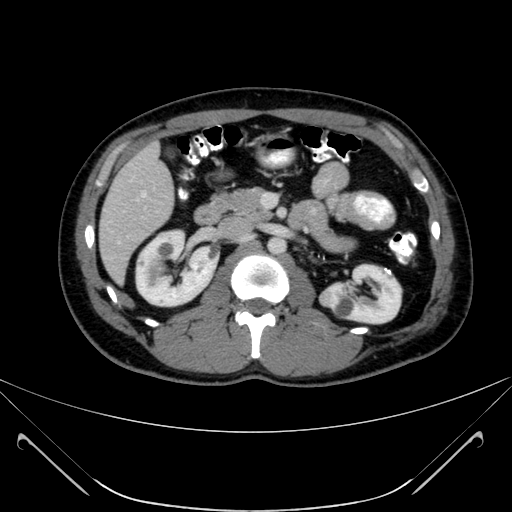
TECHNIQUE: Axial slice of a contrast-enhanced CT (venous phase), soft-tissue window (W 360, L 60).
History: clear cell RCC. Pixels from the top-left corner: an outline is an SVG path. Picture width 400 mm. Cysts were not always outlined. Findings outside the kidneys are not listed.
FINDINGS:
1. Edge of the right renal mass (part 1 of 2): 13 × 11 mm; outline M155 260H161L164 265V269L157 275L151 268V264Z.
2. The picture shows the edge of the right renal mass (part 2 of 2), 13 × 12 mm; outline M166 242L171 244L173 247V251L167 257H163L158 253L157 250L161 243Z.
3. Right kidney: 71 × 59 mm; outline M178 228L183 230L186 241L193 245L192 250L209 245L208 258L213 259L218 254L219 258L208 284L193 299L172 307L157 306L138 293L134 280L135 262L139 251L159 232Z.
4. The left kidney is seen (65 × 47 mm); outline M362 264H373L389 270L396 278L401 289V300L396 316L384 323H361L345 319L354 307L352 300L347 297L339 299L332 311L320 303L319 297L330 284L350 278L352 270Z.